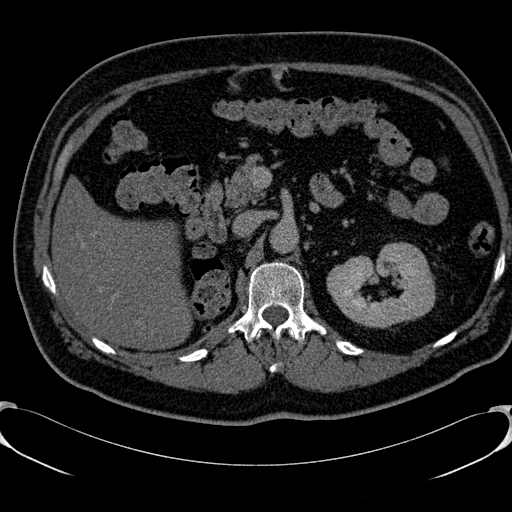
Picture 1: Axial slice of a contrast-enhanced CT (venous phase), soft-tissue window (W 450, L 110).
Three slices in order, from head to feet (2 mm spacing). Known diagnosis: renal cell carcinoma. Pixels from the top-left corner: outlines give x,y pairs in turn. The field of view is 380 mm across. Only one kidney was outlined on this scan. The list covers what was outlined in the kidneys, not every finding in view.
[{"finding": "left kidney", "details": "83 mm in long axis, mean 115 HU", "outline": "(392,243,405,243,418,248,435,285,434,305,419,317,388,327,366,326,348,318,327,290,326,278,331,268,352,257,366,256,374,263,381,248)"}]
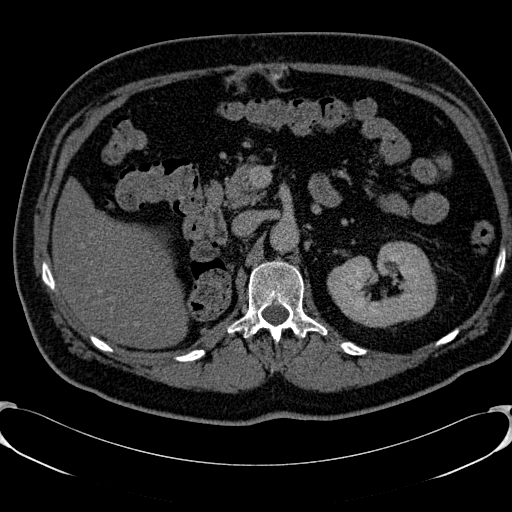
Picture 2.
[{"finding": "left kidney", "details": "83 mm in long axis, about 115 HU", "outline": "(401,240,420,248,435,275,437,289,433,307,420,317,383,327,369,326,347,316,332,299,327,289,327,276,333,268,348,259,364,256,375,267,379,251,387,243)"}]
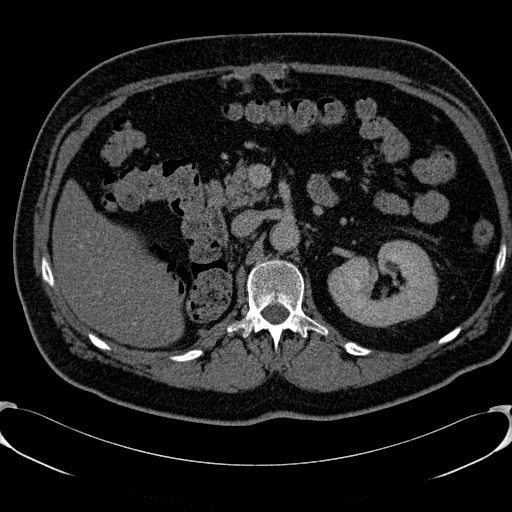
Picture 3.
[{"finding": "left kidney", "details": "84 × 66 mm, mean 115 HU", "outline": "(396,239,408,240,424,250,438,278,438,292,433,308,416,318,386,326,367,325,346,315,328,290,327,279,332,270,354,255,370,259,376,264,380,248)"}]